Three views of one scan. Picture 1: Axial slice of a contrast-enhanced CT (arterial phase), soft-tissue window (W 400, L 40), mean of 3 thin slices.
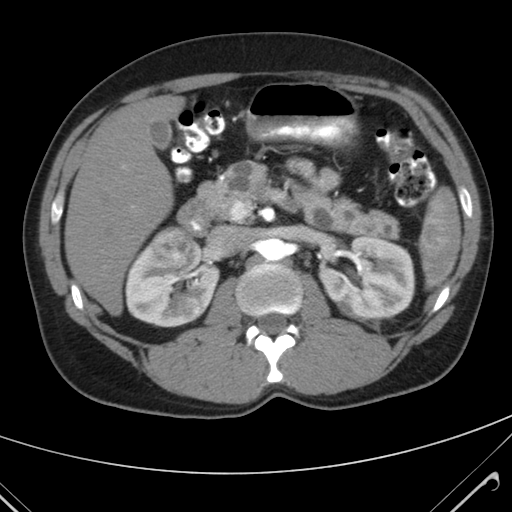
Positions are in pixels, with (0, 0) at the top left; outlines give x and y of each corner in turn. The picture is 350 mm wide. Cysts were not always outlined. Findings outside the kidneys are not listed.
Right kidney: <outline>150 242 151 256 162 269 177 271 187 266 195 255 196 244 204 258 218 270 218 280 209 304 191 322 163 327 144 322 128 311 125 292 128 272</outline>. The picture shows a mass in the right kidney, 32 × 30 mm, mean 80 HU; <outline>167 227 182 228 193 238 196 246 192 262 178 270 162 268 152 256 150 245 152 239 159 231</outline>. The picture shows the left kidney, 67 × 55 mm, averaging 110 HU; <outline>376 238 391 242 408 253 413 266 414 290 402 312 387 317 368 318 353 314 347 305 332 301 319 278 319 271 325 268 334 269 347 274 354 284 360 285 356 268 347 254 354 239</outline>.
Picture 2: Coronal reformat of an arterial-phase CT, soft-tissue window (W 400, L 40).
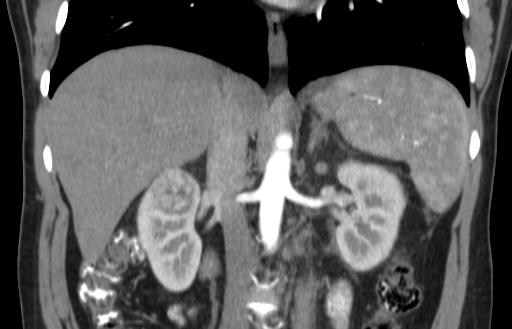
The right kidney is seen (averaging 115 HU); <outline>189 173 198 183 200 190 194 228 201 240 201 255 190 286 184 290 175 291 162 286 152 271 138 236 137 212 140 199 149 186 151 198 161 211 169 215 180 215 189 211 197 191 194 181</outline>. A mass in the right kidney is seen (34 mm in long axis, averaging 85 HU); <outline>165 168 181 168 194 181 196 191 194 201 189 211 181 214 169 214 162 211 152 198 150 190 151 183</outline>. The picture shows the left kidney, 76 × 44 mm, about 115 HU; <outline>346 162 374 164 385 168 397 178 405 200 390 252 379 264 362 271 351 268 344 261 336 236 341 219 354 206 349 190 342 185 337 175 340 165</outline>.
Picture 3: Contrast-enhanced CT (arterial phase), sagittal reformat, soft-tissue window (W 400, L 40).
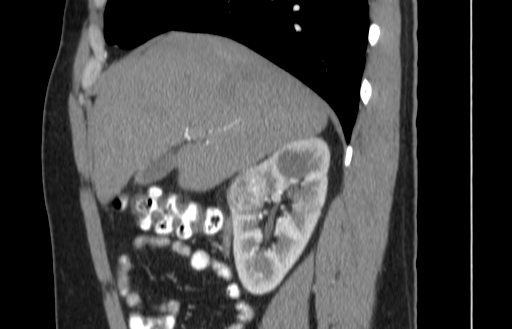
Mass in the right kidney: 34 × 29 mm, about 95 HU; <outline>255 167 264 173 269 181 270 192 267 201 264 203 260 211 255 214 239 214 229 206 227 202 227 190 237 173 245 168</outline>. The picture shows the right kidney, <outline>305 137 321 137 328 146 330 156 325 202 303 251 278 286 266 293 252 294 245 289 238 277 230 208 240 215 255 215 263 206 270 210 274 204 267 202 271 192 270 181 256 165 288 142</outline>.
Over the whole scan the mass in the right kidney measures 32 × 30 × 33 mm (long axis, short axis, height), about 15 mL. Pathologic stage pT1a, which fits its size.
Tissue diagnosis of the mass in the right kidney: clear cell RCC.